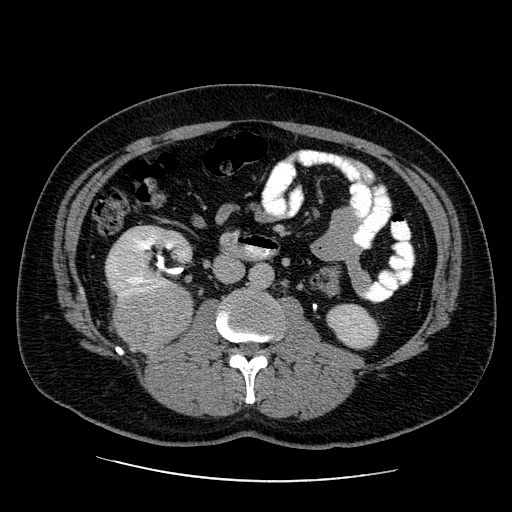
Picture 1: Delayed-phase CT, axial slice, soft-tissue window (W 360, L 60).
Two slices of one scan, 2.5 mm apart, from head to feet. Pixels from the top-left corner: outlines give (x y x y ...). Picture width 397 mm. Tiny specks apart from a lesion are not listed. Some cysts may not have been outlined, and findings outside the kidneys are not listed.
FINDINGS:
1. The right kidney is seen (7.3 × 5.4 cm); outline (152 224 184 235 192 252 191 264 177 280 180 283 165 281 131 290 116 299 107 286 104 263 110 248 124 231 136 225).
2. The region outlined for the tumor in the right kidney is seen; outline (166 282 185 287 191 293 193 301 190 325 175 339 155 351 144 353 133 351 112 328 110 323 116 300 129 292).
3. The left kidney is seen (4.4 cm in long axis, about 125 HU); outline (343 304 354 304 364 308 378 327 378 335 374 343 361 349 344 344 328 325 326 319 327 312).
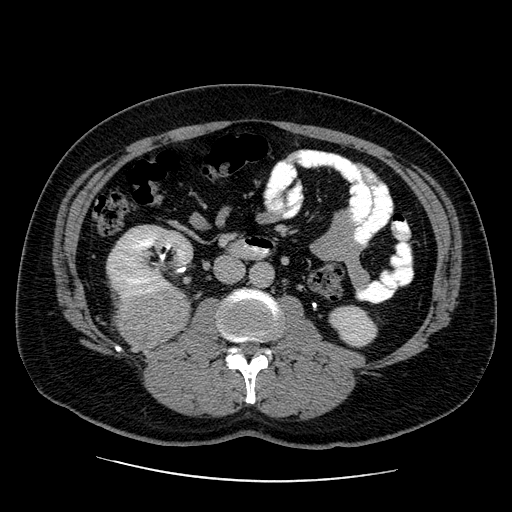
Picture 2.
FINDINGS:
1. The picture shows the right kidney, 7.2 × 5.6 cm; outline (154 224 176 230 190 240 192 247 190 267 176 279 164 275 176 286 159 285 119 299 111 290 105 270 107 256 116 240 133 226).
2. The picture shows the region outlined for the tumor in the right kidney, outline (164 285 183 290 189 299 191 309 189 321 184 329 174 338 151 349 133 350 113 324 113 316 120 299).
3. The picture shows the left kidney, 4.0 cm in long axis, averaging 125 HU; outline (347 306 357 307 365 311 375 325 375 336 367 344 362 346 354 346 340 339 337 330 330 323 330 312 337 308).
IMPRESSION: Tissue diagnosis of the tumor in the right kidney: renal cell carcinoma of the clear cell type.